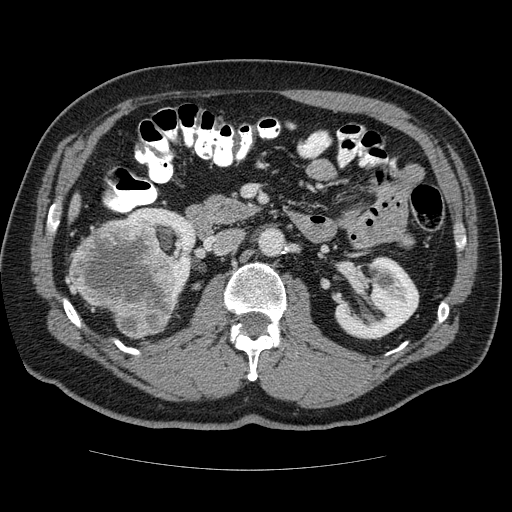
Picture 1: Venous-phase CT, axial slice, soft-tissue window.
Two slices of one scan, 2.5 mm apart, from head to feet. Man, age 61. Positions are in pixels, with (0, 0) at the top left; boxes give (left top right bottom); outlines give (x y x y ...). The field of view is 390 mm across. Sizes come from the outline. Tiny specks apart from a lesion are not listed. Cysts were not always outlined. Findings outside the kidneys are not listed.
A tumor in the right kidney is seen (94 mm in long axis); outline (130 218 150 225 156 233 161 249 173 263 177 283 177 300 163 330 142 338 129 338 118 329 111 311 89 304 70 283 68 274 72 252 82 238 101 224 111 220). Right kidney: outline (160 208 178 214 191 224 195 240 190 254 189 275 179 293 174 263 168 255 174 248 175 237 172 236 169 249 162 250 151 225 128 217 135 211). Left kidney: outline (379 257 391 259 405 270 415 285 418 301 415 311 398 328 379 338 363 339 348 334 335 317 339 298 342 297 348 301 356 313 362 306 376 314 367 299 371 286 368 283 362 287 362 282 371 277 370 265). The outer part of the cyst in the middle part of the left kidney is seen (16 mm in long axis); outline (377 274 389 274 393 279 393 283 388 287 380 287 375 282 375 275).
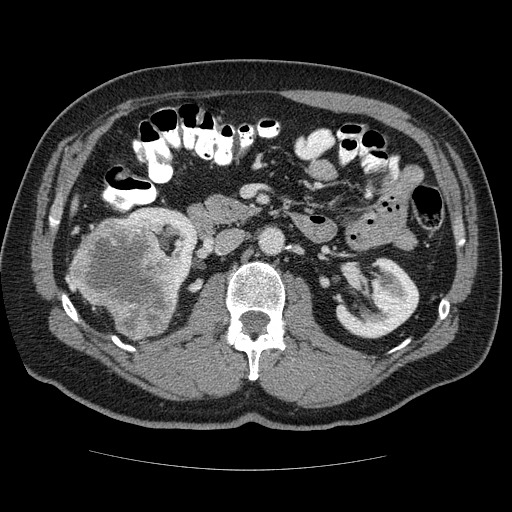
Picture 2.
A tumor in the right kidney is seen (98 mm in long axis); outline (129 215 150 224 161 249 173 262 179 288 177 300 166 329 159 335 138 340 129 339 115 329 114 320 106 308 90 303 69 282 69 266 83 237 107 218). Right kidney: outline (148 207 166 208 181 213 193 224 197 239 188 274 179 287 174 262 168 256 176 236 172 236 164 251 151 225 132 217 131 213). Left kidney (part 1 of 2): box (357 283 365 294). The picture shows the left kidney (part 2 of 2), outline (378 259 388 259 399 265 415 284 418 293 415 309 405 322 384 335 374 338 355 335 337 317 339 299 342 298 355 315 362 306 376 311 369 297 372 289 371 281 380 273 374 264). The edge of the cyst in the middle part of the left kidney is seen (9 mm in long axis); box (381 275 391 285).
The tumor in the right kidney proved to be clear cell renal cell carcinoma.